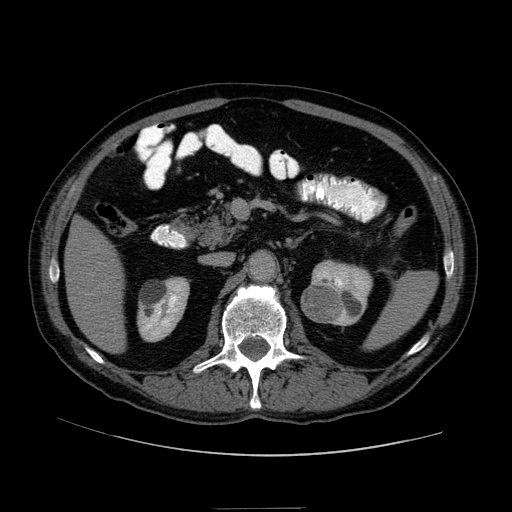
Picture 1: Contrast-enhanced CT, axial slice, soft-tissue window (W 450, L 110).
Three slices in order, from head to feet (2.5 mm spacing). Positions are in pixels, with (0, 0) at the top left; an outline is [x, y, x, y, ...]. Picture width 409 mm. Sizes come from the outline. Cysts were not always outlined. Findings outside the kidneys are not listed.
| Finding | Details | Position |
|---|---|---|
| Cyst in the upper pole of the right kidney | 3.1 × 2.0 cm | outline [149, 280, 162, 281, 166, 286, 166, 293, 159, 302, 152, 305, 153, 311, 150, 316, 147, 316, 144, 311, 145, 306, 139, 299, 139, 292, 142, 286] |
| Right kidney | – | outline [170, 276, 186, 277, 189, 280, 190, 292, 176, 327, 159, 341, 145, 342, 136, 323, 138, 299, 145, 306, 144, 314, 149, 317, 154, 311, 152, 306, 166, 293, 163, 280] |
| Left renal mass | 5.0 × 3.6 cm | outline [326, 279, 328, 284, 340, 292, 348, 291, 359, 300, 360, 313, 349, 315, 343, 307, 338, 318, 330, 323, 316, 322, 303, 314, 300, 297, 308, 285, 321, 283] |
| Left kidney | – | outline [332, 259, 362, 266, 373, 278, 367, 305, 360, 319, 353, 324, 341, 326, 331, 323, 343, 308, 349, 315, 360, 314, 359, 300, 348, 291, 340, 291, 329, 284, 326, 278, 321, 283, 310, 284, 315, 265, 323, 260] |
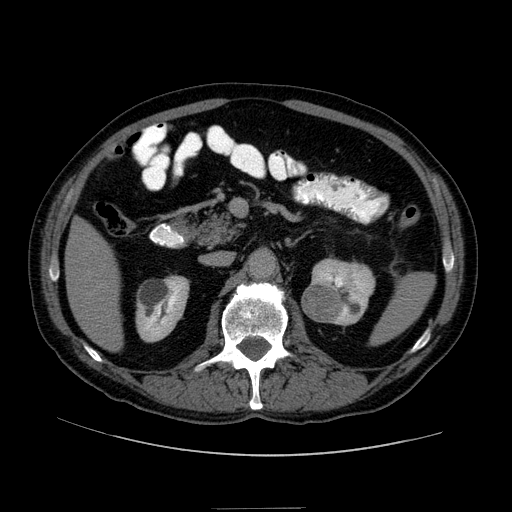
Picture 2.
| Finding | Details | Position |
|---|---|---|
| Cyst in the upper pole of the right kidney | 3.2 × 2.2 cm | outline [150, 279, 160, 279, 167, 286, 168, 292, 166, 297, 153, 307, 152, 314, 147, 316, 145, 313, 146, 306, 140, 302, 138, 297, 141, 285, 146, 280] |
| Right kidney | – | outline [170, 274, 185, 277, 190, 282, 189, 296, 182, 317, 175, 329, 161, 340, 152, 343, 144, 342, 139, 336, 135, 325, 136, 294, 140, 285, 137, 298, 145, 306, 144, 314, 147, 316, 152, 314, 153, 308, 168, 292, 162, 278] |
| Left renal mass | 4.9 × 3.1 cm | outline [325, 284, 333, 286, 343, 297, 347, 295, 348, 300, 358, 303, 360, 310, 351, 314, 344, 303, 335, 320, 318, 322, 303, 312, 300, 301, 308, 285] |
| Left kidney | – | outline [332, 257, 362, 263, 371, 269, 375, 277, 374, 291, 360, 320, 353, 324, 343, 326, 331, 323, 341, 313, 343, 303, 349, 313, 354, 315, 360, 310, 359, 303, 349, 300, 346, 295, 343, 297, 331, 284, 310, 284, 312, 269, 322, 259] |
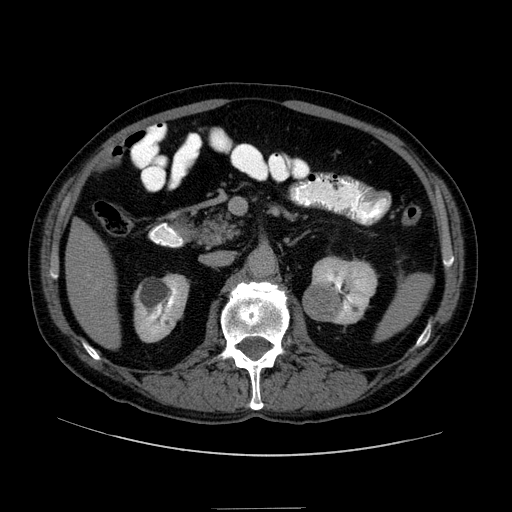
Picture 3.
| Finding | Details | Position |
|---|---|---|
| Cyst in the upper pole of the right kidney | 2.8 × 2.4 cm | outline [148, 277, 159, 278, 169, 288, 169, 294, 157, 306, 148, 310, 139, 299, 142, 282] |
| Right kidney | – | outline [168, 272, 183, 275, 189, 280, 189, 290, 182, 317, 161, 340, 151, 343, 142, 341, 133, 326, 131, 298, 134, 289, 144, 279, 138, 299, 147, 310, 151, 310, 170, 294, 169, 287, 160, 278] |
| Left renal mass | 3.4 × 3.0 cm | outline [310, 285, 330, 285, 341, 301, 341, 309, 332, 320, 329, 321, 316, 320, 304, 311, 302, 297, 305, 290] |
| Left kidney | 5.9 × 5.3 cm | outline [329, 255, 367, 261, 377, 275, 376, 291, 362, 318, 345, 326, 331, 322, 342, 308, 342, 300, 333, 287, 311, 283, 315, 262] |